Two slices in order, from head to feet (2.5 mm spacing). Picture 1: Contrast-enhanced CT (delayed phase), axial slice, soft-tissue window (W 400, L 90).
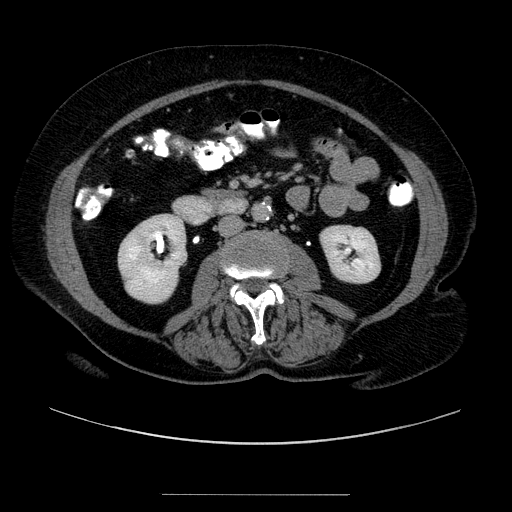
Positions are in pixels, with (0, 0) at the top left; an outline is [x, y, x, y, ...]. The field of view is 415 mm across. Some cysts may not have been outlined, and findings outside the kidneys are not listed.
- Right kidney: 76 × 56 mm; outline [157, 214, 172, 214, 180, 217, 184, 225, 186, 262, 180, 267, 178, 283, 167, 301, 143, 303, 131, 297, 124, 289, 118, 269, 118, 247, 126, 234, 145, 218]
- Left kidney: 60 mm in long axis; outline [339, 224, 362, 227, 368, 230, 377, 244, 380, 261, 377, 277, 366, 283, 357, 284, 333, 277, 319, 241, 319, 232, 329, 226]
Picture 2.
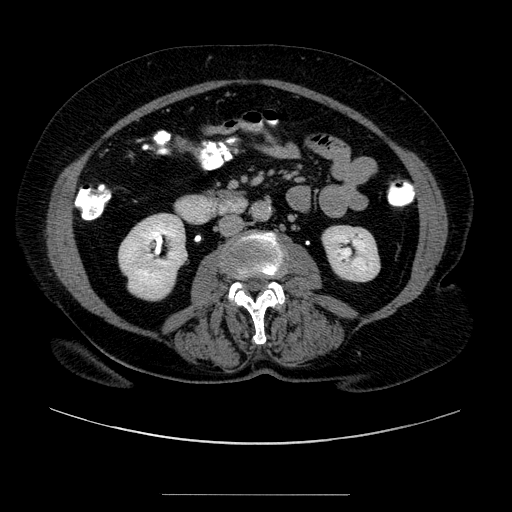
- Right kidney: 74 × 55 mm; outline [159, 213, 172, 214, 179, 217, 183, 224, 187, 260, 179, 267, 175, 284, 167, 296, 157, 301, 143, 300, 127, 290, 127, 279, 118, 265, 118, 248, 131, 228, 143, 218]
- Left kidney: 57 mm in long axis; outline [335, 225, 349, 225, 368, 230, 377, 246, 380, 267, 377, 276, 363, 282, 338, 278, 329, 265, 321, 241, 323, 230]